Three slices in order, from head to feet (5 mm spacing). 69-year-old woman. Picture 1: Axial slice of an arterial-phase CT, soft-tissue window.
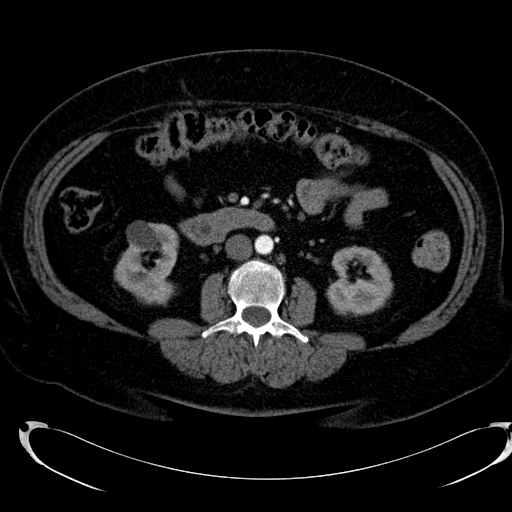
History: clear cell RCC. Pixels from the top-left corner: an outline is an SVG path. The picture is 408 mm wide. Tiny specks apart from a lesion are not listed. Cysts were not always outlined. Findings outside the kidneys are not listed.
- Cyst in the lower pole of the right kidney: 28 mm in long axis; outline M137 221L148 223L155 232L158 243L154 247L147 249L137 247L128 241L126 231L127 227Z
- Right kidney: outline M151 222L167 224L177 233L179 240L176 261L167 277L176 287L175 294L164 305L143 303L114 279V269L129 243L147 250L141 255V263L146 268L153 266V261L160 257L158 251L149 249L159 242L149 224Z
- Left kidney: 59 × 56 mm; outline M341 248H369L375 250L387 264L393 285L391 295L381 308L356 315L341 314L331 308L326 292L329 284L338 277L331 263L335 252Z
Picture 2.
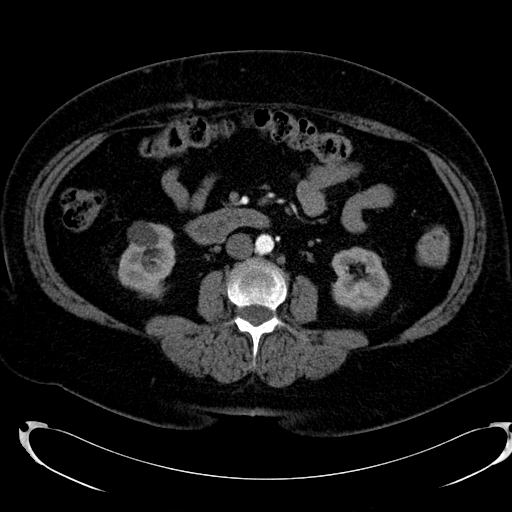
- Cyst in the lower pole of the right kidney: 26 × 22 mm; outline M138 221L149 223L158 234L157 243L151 247L136 246L130 242L128 236L129 228Z
- Right kidney: 61 × 45 mm; outline M151 222L164 225L173 232L175 262L163 280L165 290L158 298L140 295L123 285L118 277L120 257L129 243L139 248H150L157 244L159 234Z
- Left kidney: 54 × 47 mm; outline M363 248L375 252L380 258L390 286L387 295L372 310L354 311L340 306L334 300L331 286L337 276L331 261L341 250Z
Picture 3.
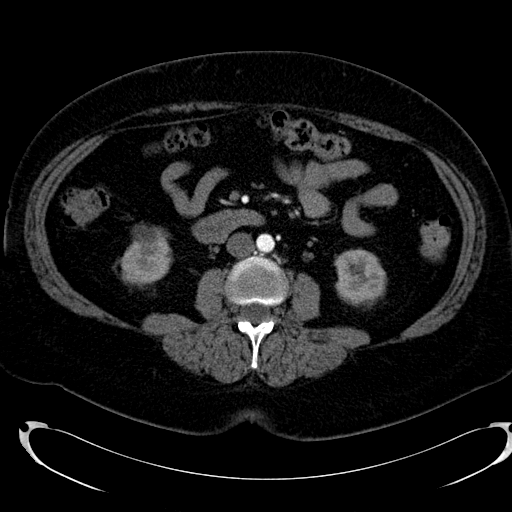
- Cyst in the lower pole of the right kidney: 20 × 16 mm; outline M136 225H144L153 228L156 234L155 240L151 243H139L133 239L132 231Z
- Right kidney: 53 × 37 mm; outline M152 227L163 229L168 234L167 243L172 259L167 273L160 279L142 286L121 279L120 260L133 241L139 244L152 243L157 234Z
- Left kidney: 49 × 44 mm; outline M360 248L373 253L385 272V291L371 304L353 305L344 301L337 293L335 284L338 276L334 261L346 250Z